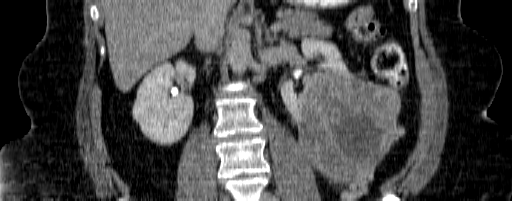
Contrast-enhanced CT (delayed phase), coronal reformat, soft-tissue window.
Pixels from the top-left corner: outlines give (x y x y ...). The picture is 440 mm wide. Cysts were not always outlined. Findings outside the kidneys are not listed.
- Right kidney: 77 mm in long axis; outline (182 59 195 68 195 78 188 92 193 103 191 121 181 139 170 145 159 145 144 136 132 112 139 85 150 70 167 61 172 64)
- Left kidney: outline (304 38 331 41 338 47 349 71 321 69 304 76 302 83 300 79 294 88 298 95 292 118 279 88 282 75 290 71 288 59 295 47 301 54 301 41)
- Left renal mass: 108 mm in long axis; outline (322 70 353 73 366 82 391 87 400 94 401 107 396 118 399 135 366 185 330 182 312 166 302 150 295 115 304 76)
The left renal mass proved to be renal cell carcinoma of the clear cell type.